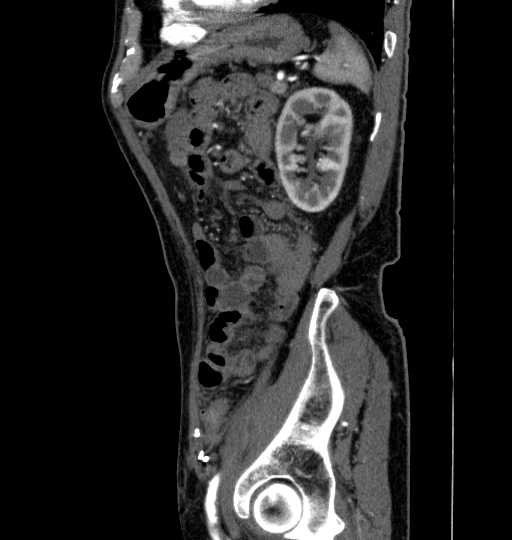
Sagittal reformat of a contrast-enhanced CT (arterial phase), soft-tissue window (W 450, L 110).
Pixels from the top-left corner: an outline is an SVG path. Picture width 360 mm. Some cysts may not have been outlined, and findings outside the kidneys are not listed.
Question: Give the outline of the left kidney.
Answer: Outline M318 87L333 90L348 103L352 115V133L348 162L338 194L324 209L307 211L292 203L279 177L275 152V132L280 113L289 95L296 91Z, 88 × 54 mm.